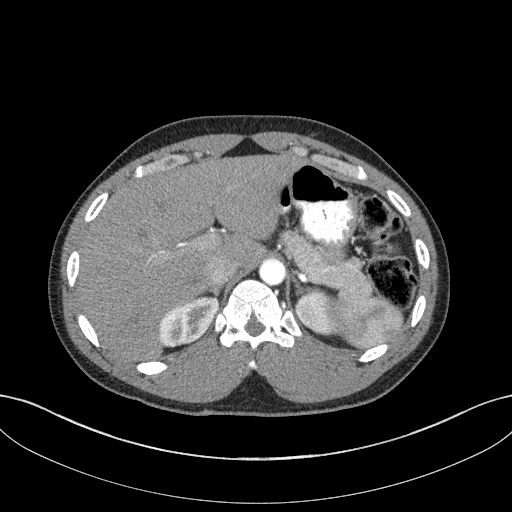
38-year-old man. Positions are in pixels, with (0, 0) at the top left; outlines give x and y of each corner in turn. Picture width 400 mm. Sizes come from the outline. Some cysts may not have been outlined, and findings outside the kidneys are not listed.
FINDINGS:
1. Right kidney: 56 × 31 mm; <outline>204 297 217 299 217 310 200 337 189 343 172 347 160 342 159 324 169 310</outline>.
2. Left kidney: 38 × 30 mm; <outline>314 289 323 290 329 296 327 309 335 328 330 334 314 332 301 323 296 313 297 300</outline>.
Axial slice of an arterial-phase CT, soft-tissue window (W 400, L 40).